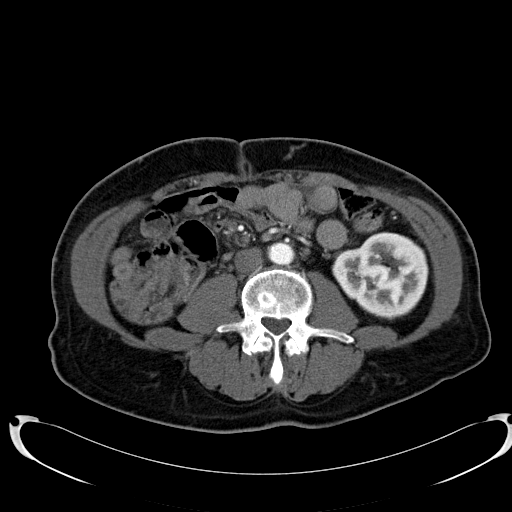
Picture 1: Axial slice of a contrast-enhanced CT (arterial phase), soft-tissue window (W 400, L 90).
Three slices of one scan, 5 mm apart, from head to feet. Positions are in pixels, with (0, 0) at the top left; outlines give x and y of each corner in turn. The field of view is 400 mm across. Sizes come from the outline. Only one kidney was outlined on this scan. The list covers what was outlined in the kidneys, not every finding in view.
- Left kidney: 7.6 cm in long axis; <outline>379 232 394 232 412 240 424 252 428 268 425 287 417 305 408 313 391 319 373 315 349 298 332 272 332 265 340 252 358 247 370 236</outline>
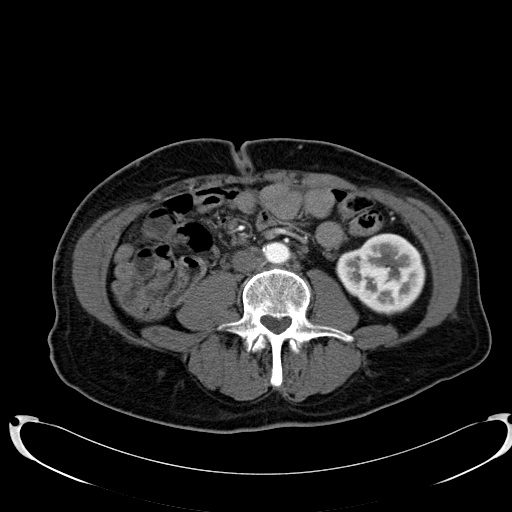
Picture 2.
- Left kidney: 7.0 cm in long axis; <outline>382 233 399 235 420 252 425 273 417 299 403 311 393 314 376 312 350 294 336 272 338 259 342 253 359 248 368 238</outline>
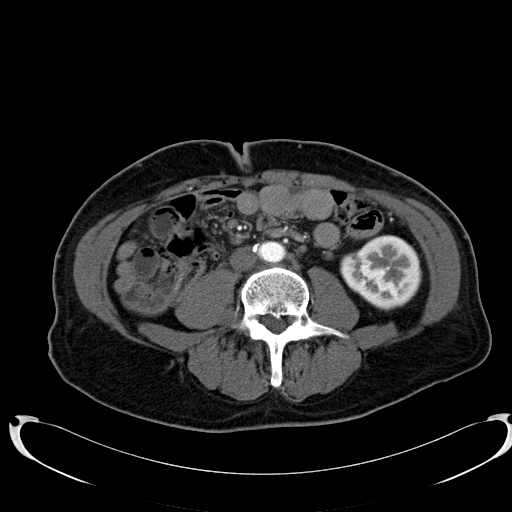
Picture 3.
- Left kidney: 6.6 × 5.8 cm; <outline>381 235 395 235 410 244 418 254 421 271 420 286 413 299 388 310 373 306 351 290 340 272 343 256</outline>